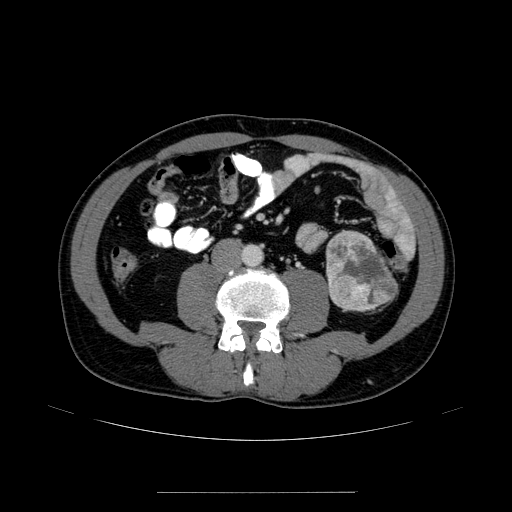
Picture 1: Axial slice of a contrast-enhanced CT, soft-tissue window (W 400, L 90).
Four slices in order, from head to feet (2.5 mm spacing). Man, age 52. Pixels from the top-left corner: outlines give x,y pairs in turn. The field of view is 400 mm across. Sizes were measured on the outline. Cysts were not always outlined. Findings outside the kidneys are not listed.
The picture shows a mass in the left kidney, 69 mm in long axis, averaging 100 HU; outline (344,229,358,231,369,236,396,280,396,298,365,311,345,311,329,297,325,274,325,250,328,240).
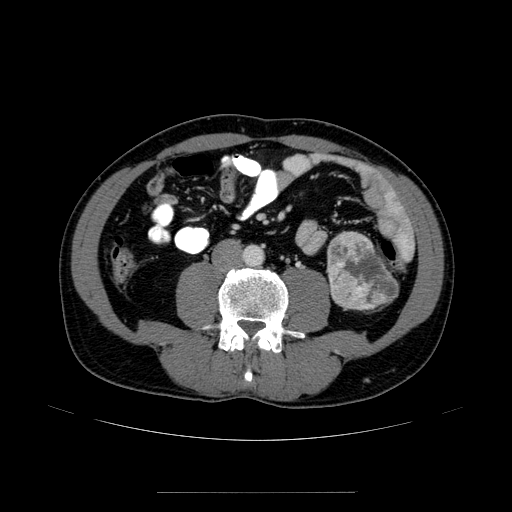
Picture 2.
Mass in the left kidney: 69 × 53 mm, about 100 HU; outline (342,231,356,231,371,239,398,283,396,298,387,304,363,310,344,309,331,299,325,271,326,252,329,241).
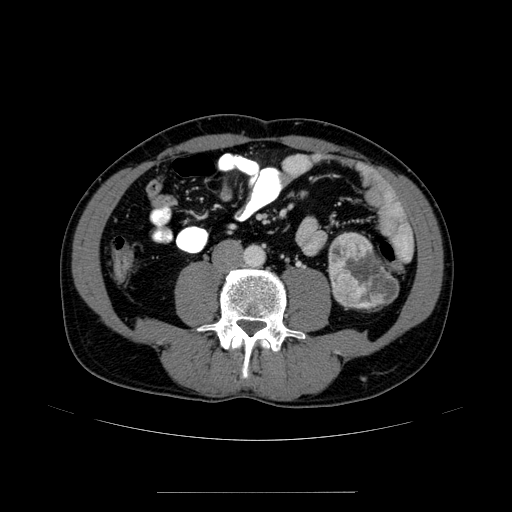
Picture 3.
A mass in the left kidney is seen (68 × 49 mm, averaging 100 HU); outline (351,231,370,240,385,269,397,280,396,299,372,308,347,308,334,299,327,271,328,250,338,234).
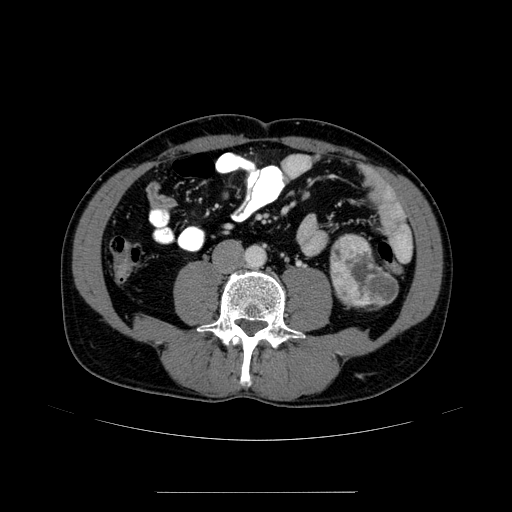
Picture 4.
Mass in the left kidney: 66 × 41 mm, mean 100 HU; outline (351,233,367,239,375,263,396,279,398,287,396,297,392,301,378,307,371,304,349,306,336,296,329,272,331,247,339,236).
Tissue diagnosis of the mass in the left kidney: clear cell renal cell carcinoma.